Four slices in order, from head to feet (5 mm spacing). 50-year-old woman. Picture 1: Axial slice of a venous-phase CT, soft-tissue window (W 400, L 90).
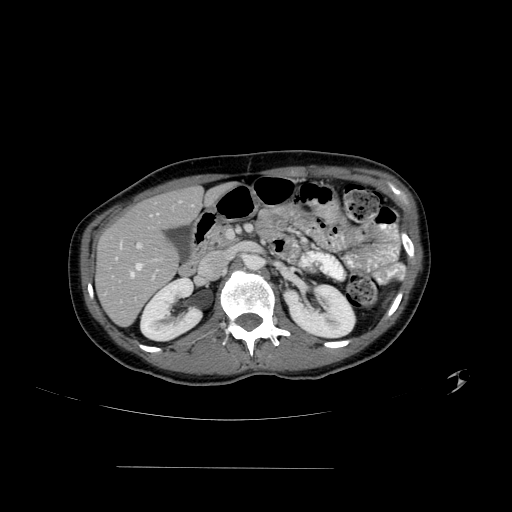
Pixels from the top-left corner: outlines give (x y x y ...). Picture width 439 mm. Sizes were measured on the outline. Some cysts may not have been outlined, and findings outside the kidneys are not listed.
- Right kidney: 64 mm in long axis; outline (178 278 190 279 193 285 192 293 202 312 198 324 176 338 166 341 156 341 144 337 139 325 145 305 158 290)
- Left kidney: 68 × 45 mm; outline (319 284 331 285 345 296 352 308 355 320 352 330 337 338 326 338 305 331 290 317 283 293 286 290 306 290 307 300 317 307 311 288)
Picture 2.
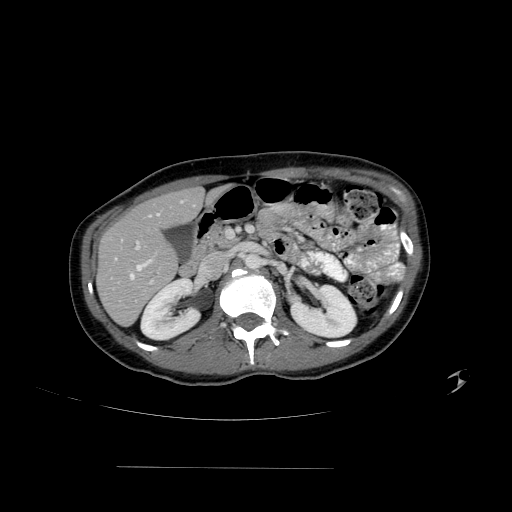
- Right kidney: 63 × 43 mm; outline (180 278 190 279 200 314 197 323 186 331 164 340 145 336 141 331 140 322 146 305 167 284)
- Left kidney: 62 × 45 mm, mean 205 HU; outline (323 284 330 284 352 304 357 319 352 331 334 338 307 331 290 314 290 297 297 295 306 304 320 308 312 291)
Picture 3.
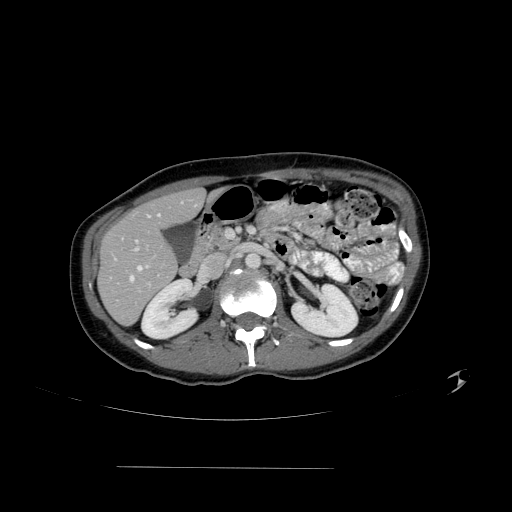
- Right kidney: 61 × 41 mm; outline (189 279 195 293 197 321 169 338 158 339 144 334 141 320 151 298 175 280)
- Left kidney: 60 mm in long axis, mean 210 HU; outline (330 283 349 299 356 311 358 322 345 335 328 337 319 335 297 324 290 311 291 304 301 297 312 307 322 308 313 293 321 285)
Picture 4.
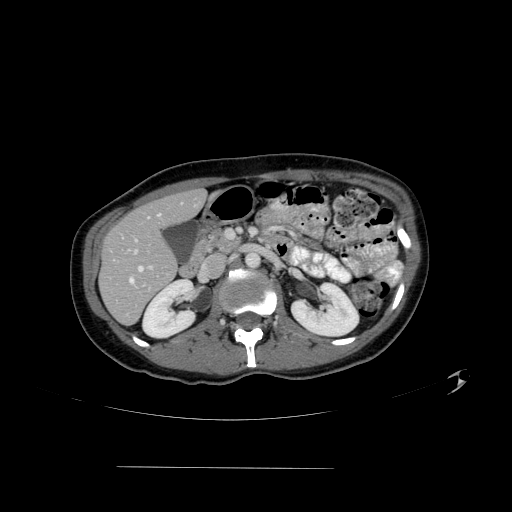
- Right kidney: 60 × 40 mm; outline (178 279 190 280 197 295 194 322 184 330 167 338 153 338 147 335 142 328 142 320 151 300 167 285)
- Left kidney: 61 mm in long axis, about 205 HU; outline (322 283 332 283 349 298 358 313 359 321 352 331 344 335 321 335 309 331 293 317 290 309 291 304 298 298 303 298 314 307 324 310 325 303 318 296 318 288)